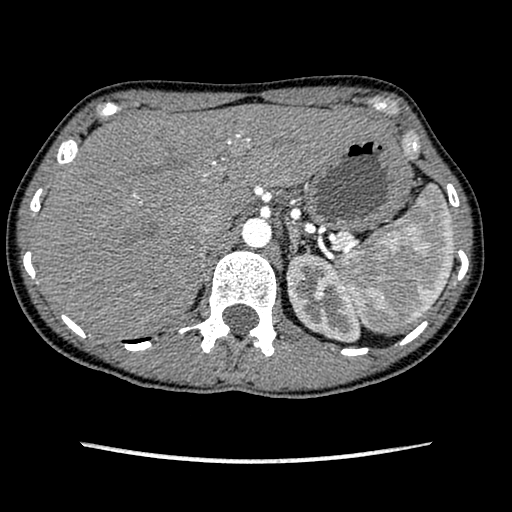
Axial slice of a contrast-enhanced CT (arterial phase), soft-tissue window (W 350, L 50).
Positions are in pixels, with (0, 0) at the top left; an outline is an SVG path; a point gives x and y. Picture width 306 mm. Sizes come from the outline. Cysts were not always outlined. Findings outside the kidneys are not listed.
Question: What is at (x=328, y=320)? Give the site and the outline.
Answer: Left kidney, 62 mm in long axis; outline M310 253L330 262L352 301L359 326L358 339L342 341L327 338L302 323L287 293V269L292 258Z.